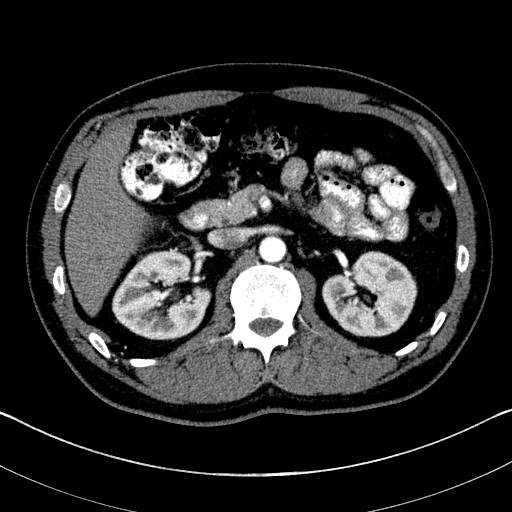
Axial slice of an arterial-phase CT, soft-tissue window.
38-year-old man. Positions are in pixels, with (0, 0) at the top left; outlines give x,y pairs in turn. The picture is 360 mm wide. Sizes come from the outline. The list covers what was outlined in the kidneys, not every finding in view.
- Right kidney: 70 × 62 mm; outline (174,248,191,261,190,274,194,275,196,282,189,279,175,287,181,299,191,292,195,286,208,289,210,299,204,316,195,329,176,338,152,339,135,334,119,323,113,313,112,301,115,291,143,256)
- Left kidney: 67 × 60 mm; outline (369,252,382,253,400,262,411,273,416,289,410,313,395,331,380,336,356,335,343,329,328,310,322,294,327,278,351,269,359,256)